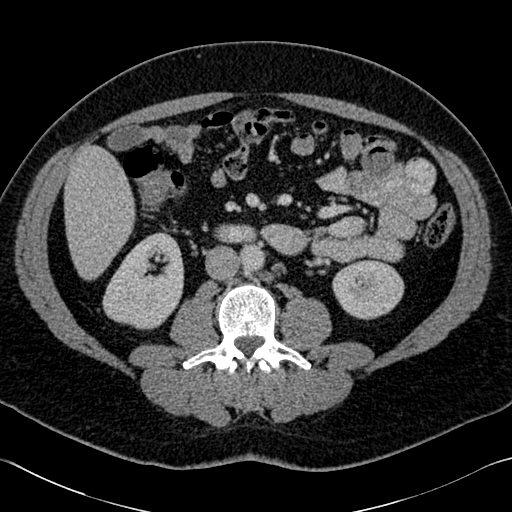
Axial slice of a contrast-enhanced CT, soft-tissue window.
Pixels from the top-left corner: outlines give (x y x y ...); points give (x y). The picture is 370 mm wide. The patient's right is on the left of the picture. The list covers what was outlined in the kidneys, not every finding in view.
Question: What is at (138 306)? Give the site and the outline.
Answer: Right kidney, 74 × 51 mm; outline (165 233 174 239 181 253 184 277 179 301 166 320 154 328 141 329 110 319 104 310 103 298 123 259 146 237).
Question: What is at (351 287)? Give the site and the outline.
Answer: Left kidney, 53 × 44 mm; outline (362 260 375 260 391 266 399 274 404 284 398 303 389 312 372 319 357 318 347 312 337 301 332 286 335 275 340 269).